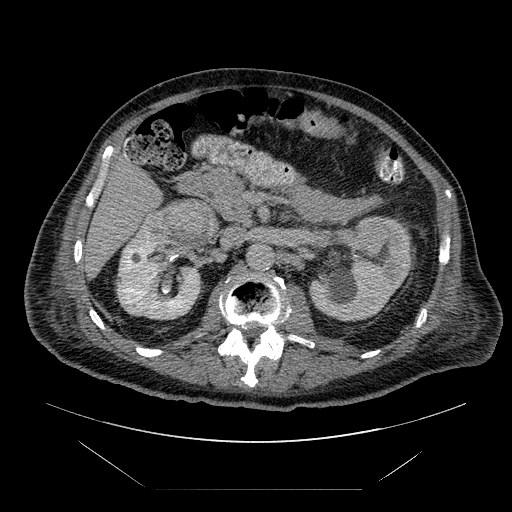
Contrast-enhanced CT, axial slice, soft-tissue window.
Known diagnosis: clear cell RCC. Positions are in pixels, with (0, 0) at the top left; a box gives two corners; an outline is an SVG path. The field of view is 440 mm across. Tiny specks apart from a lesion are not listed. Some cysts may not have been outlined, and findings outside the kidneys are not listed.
- Cyst in the right kidney: 11 × 9 mm; box x1=131 y1=252 x2=141 y2=263
- Right kidney: 88 × 78 mm; outline M143 223L155 242L195 250L200 260V293L189 312L178 318L161 320L131 315L124 311L116 297L115 282L120 253Z
- Right renal mass: 65 mm in long axis; outline M183 198H193L208 203L215 211L219 223L214 242L193 249L155 242L149 235L144 221L149 213L160 210L167 203Z
- Left kidney (part 1 of 2): box x1=334 y1=255 x2=342 y2=263
- Left kidney (part 2 of 2): outline M366 217L393 218L408 231L410 267L407 277L386 305L371 317L353 321L333 318L319 311L313 304L309 292V287L315 279L326 277L327 298L337 305H346L357 294L356 280L349 270L350 261L345 258L349 251L345 242L347 235L360 220Z
- Outer part of the cyst in the left kidney (part 1 of 2): 33 × 27 mm; outline M341 267L351 272L357 288L356 294L353 300L345 304H337L327 298L326 293V283L329 273Z
- Outer part of the cyst in the left kidney (part 2 of 2): 18 mm in long axis; outline M374 237H377L380 240L379 250L374 251L365 250L360 246L362 243L371 242Z